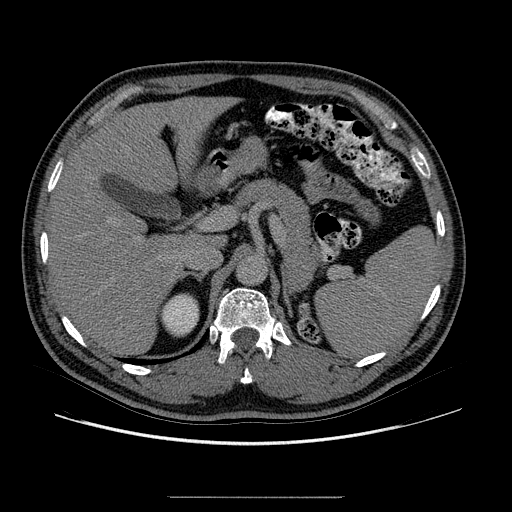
Picture 1: Delayed-phase CT, axial slice, soft-tissue window (W 450, L 110), mean of 5 thin slices.
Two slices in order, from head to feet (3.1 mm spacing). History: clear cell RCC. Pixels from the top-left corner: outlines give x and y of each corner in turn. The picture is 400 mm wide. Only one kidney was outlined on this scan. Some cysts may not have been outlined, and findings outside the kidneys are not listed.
- Right kidney: 3.6 × 3.0 cm, mean 170 HU; <outline>186 293 197 300 199 308 199 316 197 323 189 333 183 336 176 337 166 330 162 323 161 314 163 306 167 300 175 295</outline>
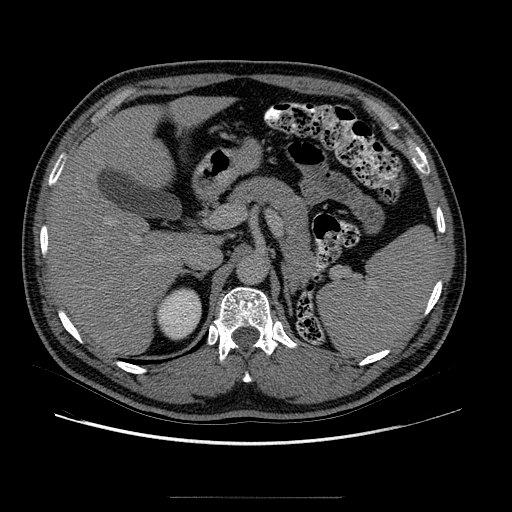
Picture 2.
- Right kidney: 4.2 × 3.4 cm, averaging 175 HU; <outline>182 288 191 289 197 293 201 303 199 321 186 336 176 340 164 335 157 323 158 306 172 292</outline>